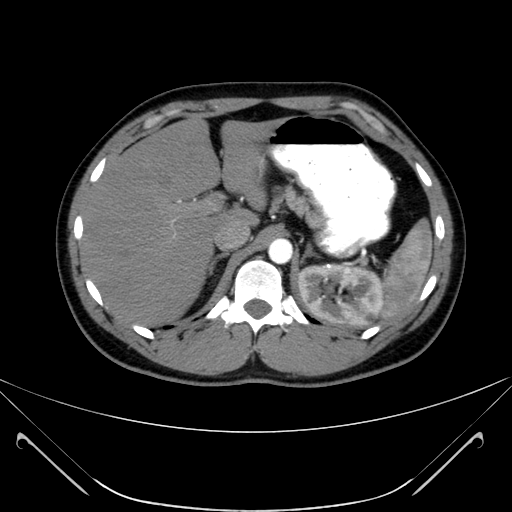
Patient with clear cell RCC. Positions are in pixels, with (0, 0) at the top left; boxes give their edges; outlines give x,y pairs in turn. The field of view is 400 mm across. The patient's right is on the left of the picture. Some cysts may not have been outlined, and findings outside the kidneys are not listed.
FINDINGS:
1. Left kidney: 7.0 cm in long axis; outline (333,263,372,271,379,278,382,292,382,305,377,317,372,312,367,314,364,319,370,324,361,326,331,323,314,317,301,299,298,281,301,269,313,265).
2. A left renal cyst is seen (0.9 × 0.8 cm); box (left=365, top=313, right=376, bottom=323).
Axial slice of a contrast-enhanced CT (arterial phase), soft-tissue window, mean of 3 thin slices.